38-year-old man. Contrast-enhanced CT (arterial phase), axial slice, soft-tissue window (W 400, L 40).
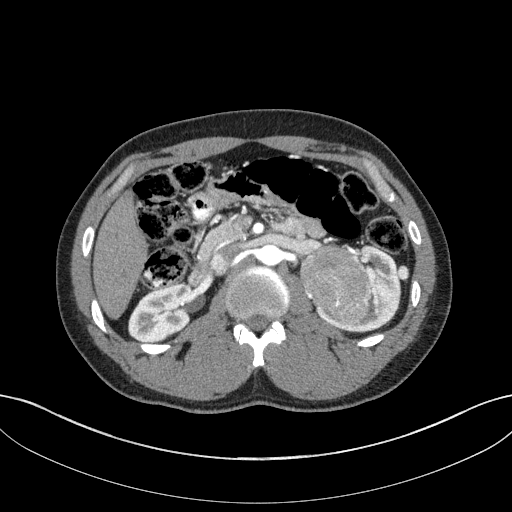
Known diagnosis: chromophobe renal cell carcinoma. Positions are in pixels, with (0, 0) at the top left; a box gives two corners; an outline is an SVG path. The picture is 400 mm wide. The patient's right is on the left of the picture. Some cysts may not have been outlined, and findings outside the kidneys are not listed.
- Right kidney: 59 × 38 mm; outline M182 284L189 287L191 298L186 306L188 320L180 330L157 341H142L131 336L129 321L141 298L165 287Z
- Right renal cyst: 4 × 4 mm; box x1=181 y1=287 x2=185 y2=291
- Tumor in the left kidney: 66 × 49 mm, about 95 HU; outline M333 244L348 248L366 272L367 308L365 315L356 323H345L334 318L314 304L305 289L300 274L301 262L322 246Z
- Left kidney: outline M372 246L391 255L396 263L400 296L395 315L388 323L366 331H350L325 321L319 315L316 306L345 324H356L365 316L369 277L348 248Z